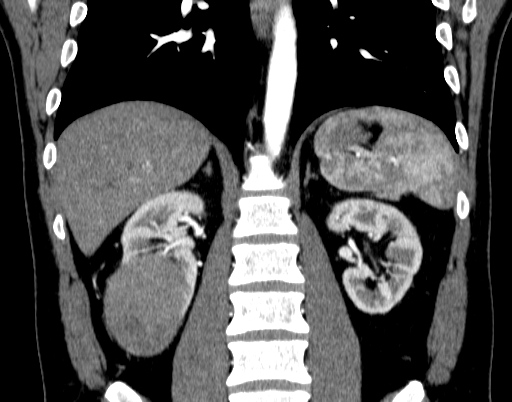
Contrast-enhanced CT (arterial phase), coronal reformat, soft-tissue window (W 300, L 70).
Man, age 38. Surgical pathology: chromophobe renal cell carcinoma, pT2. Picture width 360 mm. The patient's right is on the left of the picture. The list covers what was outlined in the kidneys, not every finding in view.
- Tumor in the right kidney: 74 mm in long axis, about 65 HU
- Right kidney
- Left kidney